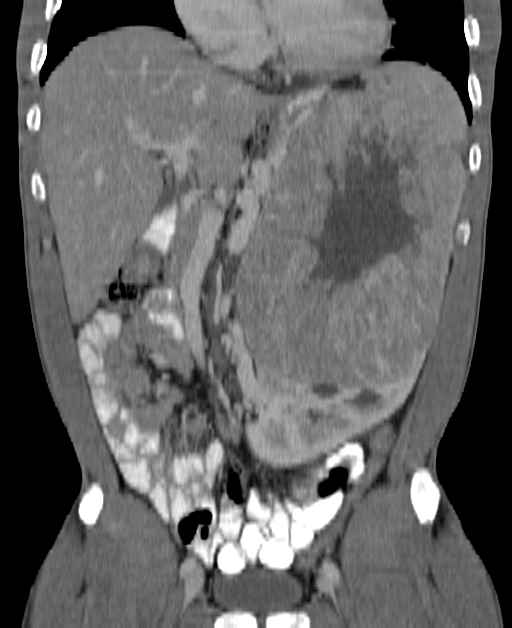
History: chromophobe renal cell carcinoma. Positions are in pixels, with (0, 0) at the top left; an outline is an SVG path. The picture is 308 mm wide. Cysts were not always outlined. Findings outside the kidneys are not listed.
- Left kidney: averaging 135 HU; outline M408 379L415 380L404 403L392 417L304 463L289 468H276L255 456L249 446L245 426L257 417L262 406L259 380L260 384H280L288 389H309L325 399L341 389H379L387 384H401Z
- Region outlined for the mass in the left kidney: outline M336 90H372L424 121L439 137L453 146L465 170V188L451 232L448 271L444 279L443 297L434 337L417 377L407 378L401 383H386L378 388H341L330 397L325 398L309 388H288L280 383H263L258 377L257 365L248 347L238 312L234 286L242 255L259 227L263 196L273 173L274 146L295 115L305 106Z
Contrast-enhanced CT, coronal reformat, soft-tissue window (W 450, L 110).